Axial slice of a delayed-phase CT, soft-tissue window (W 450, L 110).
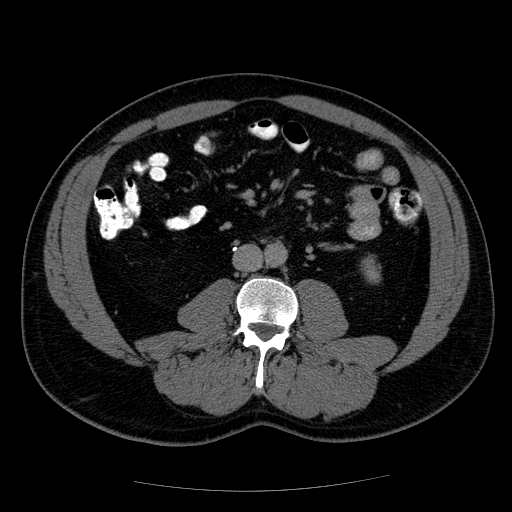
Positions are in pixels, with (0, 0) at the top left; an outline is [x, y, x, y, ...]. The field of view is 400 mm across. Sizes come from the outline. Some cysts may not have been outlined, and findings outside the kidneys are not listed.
The left kidney is seen (24 × 16 mm, about 60 HU); outline [369, 254, 374, 255, 376, 263, 380, 266, 380, 278, 377, 283, 371, 283, 367, 281, 360, 268, 362, 258].